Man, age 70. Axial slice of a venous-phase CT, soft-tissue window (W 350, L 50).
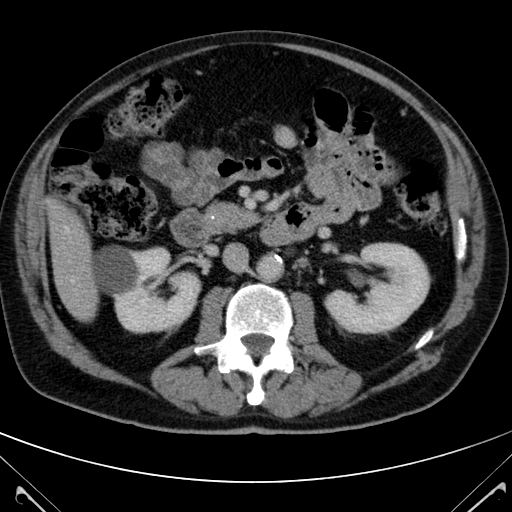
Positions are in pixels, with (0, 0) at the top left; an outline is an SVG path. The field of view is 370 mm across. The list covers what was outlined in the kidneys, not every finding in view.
- Right renal cyst: 41 × 38 mm; outline M113 245L130 249L140 272L135 290L119 295H109L99 291L94 284L90 270L91 253Z
- Right kidney: 66 mm in long axis; outline M164 247L170 254L171 264L178 259L182 264L175 271L188 270L199 278L200 290L189 317L173 329L132 332L118 322L112 296L133 291L138 285L141 272L131 250Z
- Left kidney: 80 × 65 mm; outline M379 242L398 243L413 249L426 264L431 280L426 298L398 327L383 333L350 332L339 328L324 304L326 295L335 290L355 294L361 302L365 299L363 294L369 288L367 283L359 286L354 285L347 270L354 268L365 275L386 279L381 274L384 270L381 267L369 269L351 264L354 255L359 254L365 245Z